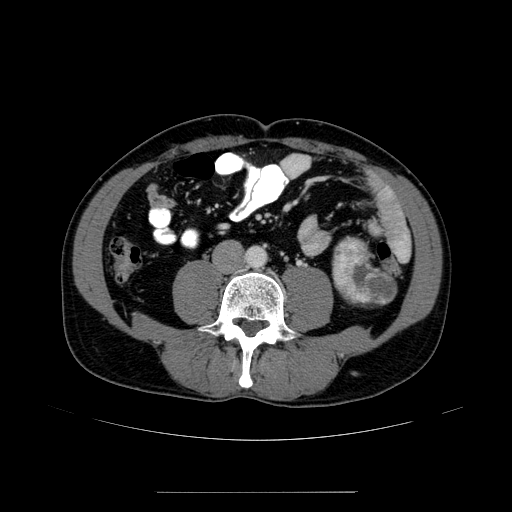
Picture 1: Axial slice of a contrast-enhanced CT, soft-tissue window.
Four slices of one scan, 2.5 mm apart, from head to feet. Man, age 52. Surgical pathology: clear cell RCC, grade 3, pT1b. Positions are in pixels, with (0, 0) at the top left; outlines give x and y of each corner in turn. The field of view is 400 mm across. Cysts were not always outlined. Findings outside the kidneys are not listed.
- Tumor in the left kidney: 62 × 39 mm; <outline>351 236 367 242 373 267 392 276 396 281 394 299 377 305 349 303 340 296 333 283 331 264 334 247 340 240</outline>
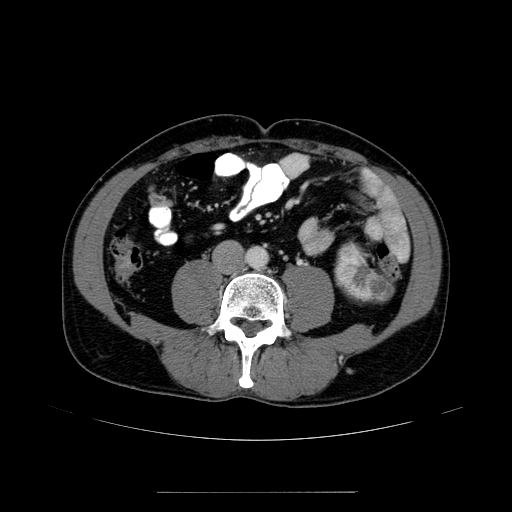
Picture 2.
- Tumor in the left kidney: 57 × 33 mm; <outline>350 241 358 244 366 253 369 267 393 282 395 291 390 299 382 302 351 299 342 292 335 281 334 266 342 244</outline>
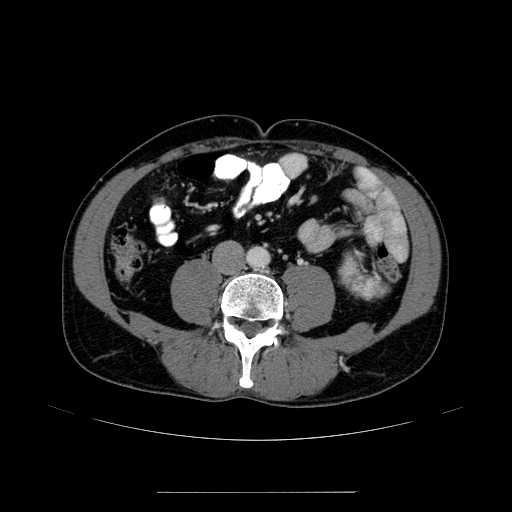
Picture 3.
- Edge of the tumor in the left kidney: 47 × 27 mm; <outline>349 251 359 252 363 272 379 277 390 285 391 291 383 297 374 299 363 299 352 294 340 283 338 275 338 268 341 263 344 253</outline>
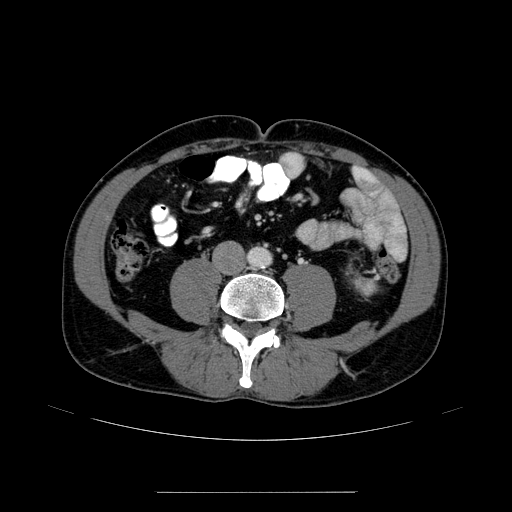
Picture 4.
- Outer part of the tumor in the left kidney: 31 mm in long axis; <outline>349 264 360 275 375 281 379 288 378 291 368 296 360 294 349 282 346 271</outline>